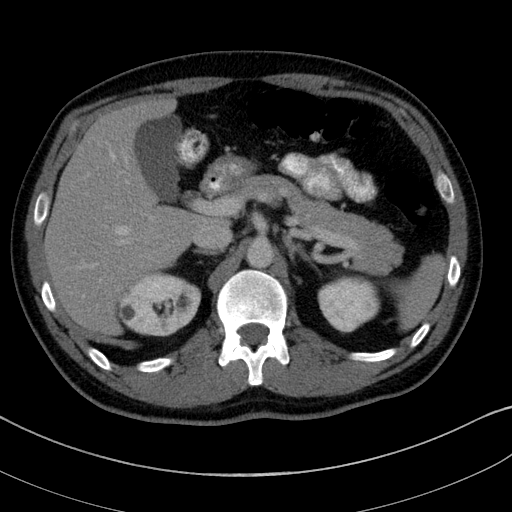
Picture 1: Contrast-enhanced CT (venous phase), axial slice, soft-tissue window (W 450, L 110), mean of 3 thin slices.
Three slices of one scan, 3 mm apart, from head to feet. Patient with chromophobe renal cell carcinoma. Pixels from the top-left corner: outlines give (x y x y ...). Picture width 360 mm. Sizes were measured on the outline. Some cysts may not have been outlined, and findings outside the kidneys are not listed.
The picture shows the right kidney, 60 × 44 mm, about 155 HU; outline (169 274 186 280 198 288 201 295 191 321 175 333 163 336 134 331 119 314 119 311 125 320 133 318 133 307 127 304 119 308 120 301 133 284 146 276). The left kidney is seen (44 mm in long axis, averaging 170 HU); outline (348 277 366 280 378 300 377 311 352 331 342 332 324 317 320 308 318 294 320 288).
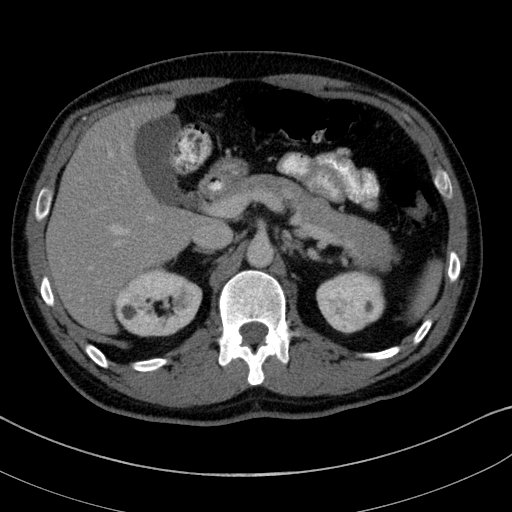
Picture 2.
The right kidney is seen (63 × 47 mm, about 155 HU); outline (161 269 175 273 201 289 202 299 194 318 170 335 134 334 127 331 116 316 115 302 118 293 130 280 148 271). The left kidney is seen (49 × 44 mm, about 170 HU); outline (349 272 361 272 377 278 384 302 378 319 348 333 336 330 327 323 316 297 318 287 326 280).
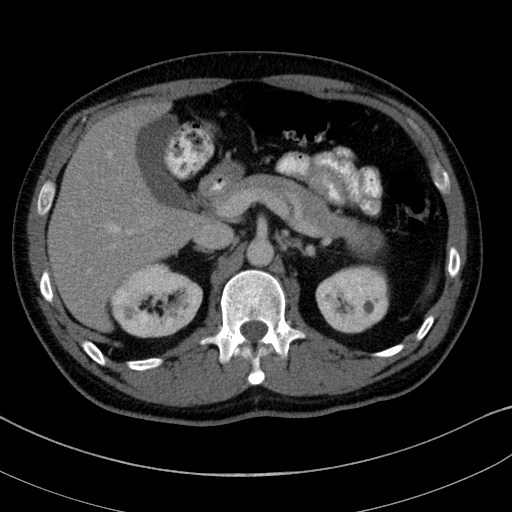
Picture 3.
The right kidney is seen (66 × 52 mm, averaging 155 HU); outline (152 264 164 264 172 270 188 276 202 289 202 301 194 317 171 335 135 336 123 330 112 313 111 300 116 289 132 273). The picture shows the left kidney, 53 mm in long axis, about 165 HU; outline (368 267 383 273 387 288 387 305 383 316 359 332 346 333 334 329 318 307 316 291 320 283 344 269).